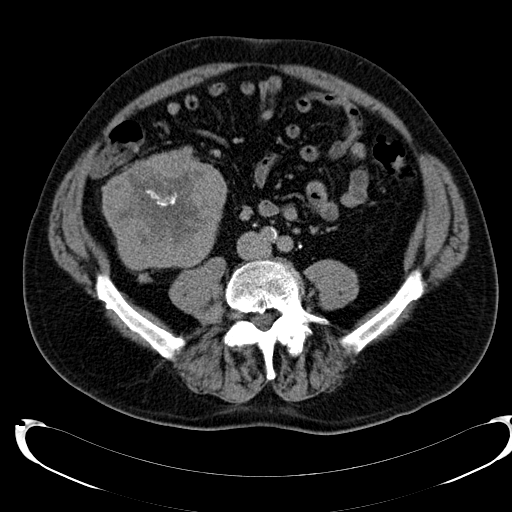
Picture 1: Delayed-phase CT, axial slice, soft-tissue window.
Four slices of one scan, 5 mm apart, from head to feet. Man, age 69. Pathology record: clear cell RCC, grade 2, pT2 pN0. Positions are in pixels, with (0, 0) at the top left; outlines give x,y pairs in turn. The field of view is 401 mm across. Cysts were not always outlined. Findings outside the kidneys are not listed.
FINDINGS: A mass in the right kidney is seen (10.7 × 9.9 cm); outline (191,147,192,155,200,162,211,165,218,170,226,185,225,200,212,248,206,258,187,267,129,268,119,255,116,238,102,213,102,186,111,177,136,161,156,153).
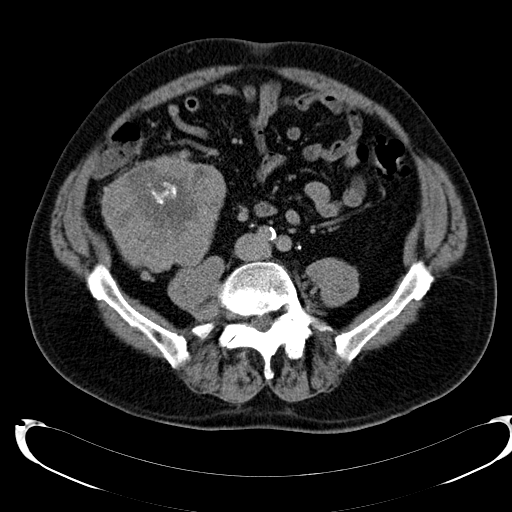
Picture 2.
FINDINGS: The picture shows a mass in the right kidney, 10.2 cm in long axis; outline (182,151,187,151,189,160,195,163,213,166,222,176,225,193,214,222,213,237,202,259,188,265,173,262,163,269,134,266,124,260,104,223,101,202,103,187,137,163).
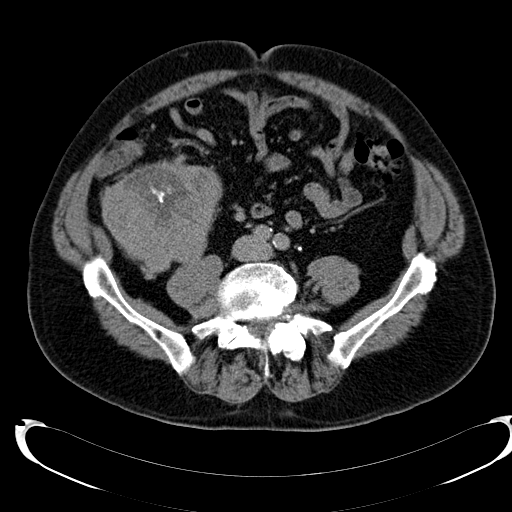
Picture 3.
FINDINGS: Mass in the right kidney: 9.8 × 8.1 cm; outline (177,159,190,166,212,168,220,180,222,190,202,255,194,259,171,259,165,264,152,265,126,256,103,222,101,198,105,187,139,167).
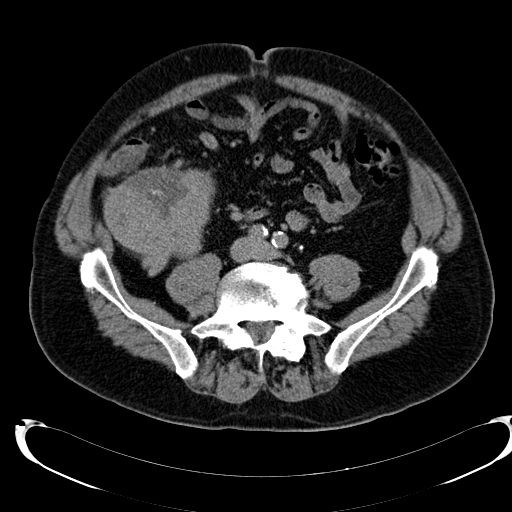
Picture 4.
FINDINGS: A mass in the right kidney is seen (9.3 × 7.5 cm); outline (171,166,178,170,210,171,214,179,215,191,209,219,203,227,201,247,197,253,186,257,172,255,167,259,157,260,143,258,125,248,113,237,103,217,103,192,109,187,118,185,138,170).